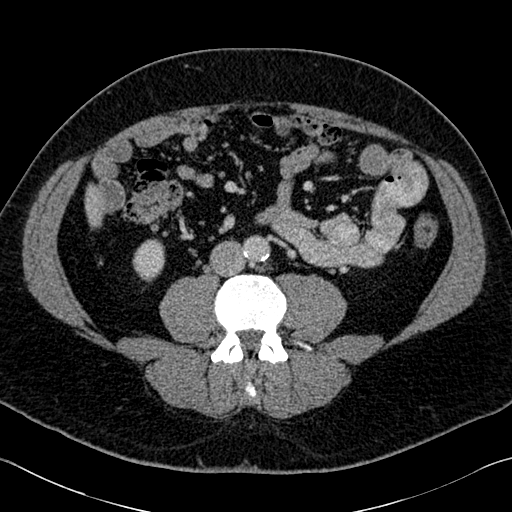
Picture 1: Axial slice of a contrast-enhanced CT, soft-tissue window (W 350, L 50).
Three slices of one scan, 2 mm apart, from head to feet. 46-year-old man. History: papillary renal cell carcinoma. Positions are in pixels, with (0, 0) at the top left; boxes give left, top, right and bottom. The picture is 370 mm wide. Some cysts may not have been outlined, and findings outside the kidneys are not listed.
FINDINGS: The picture shows the right kidney, 30 × 23 mm, about 100 HU; <box>133 240 164 280</box>.
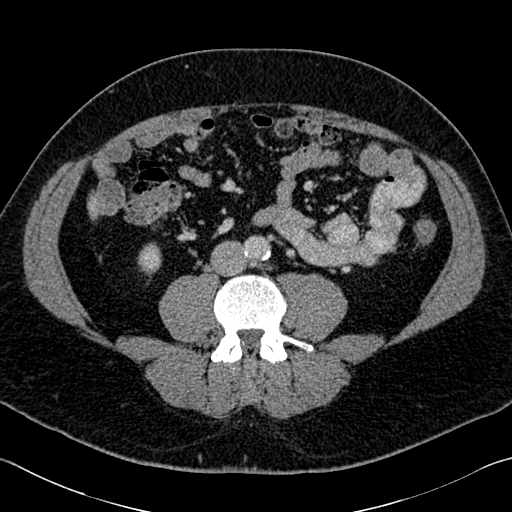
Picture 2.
FINDINGS: The picture shows the right kidney, 24 × 18 mm, mean 85 HU; <box>137 243 161 275</box>.
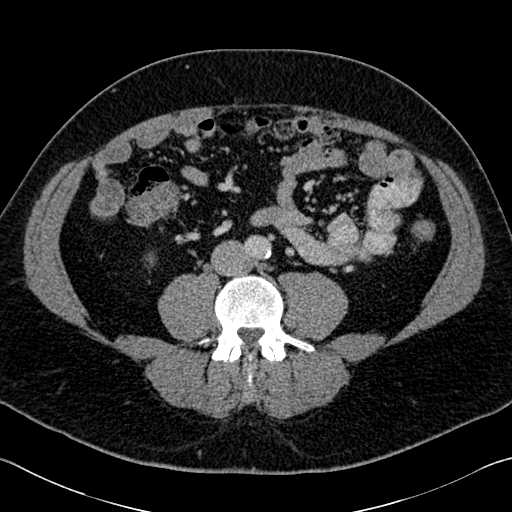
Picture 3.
FINDINGS: The right kidney is seen (5 mm in long axis); <box>149 257 152 263</box>.